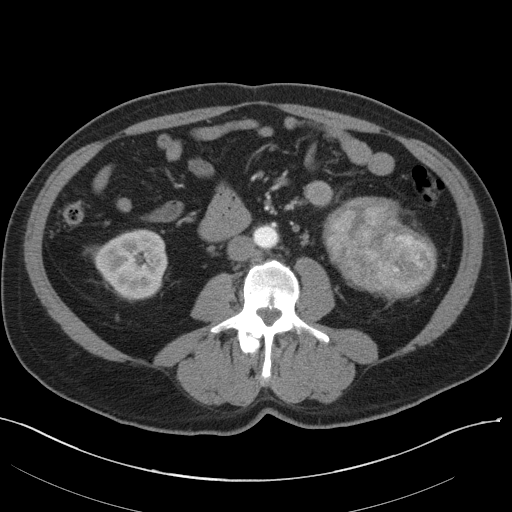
Picture 1: Axial slice of a contrast-enhanced CT, soft-tissue window (W 400, L 40).
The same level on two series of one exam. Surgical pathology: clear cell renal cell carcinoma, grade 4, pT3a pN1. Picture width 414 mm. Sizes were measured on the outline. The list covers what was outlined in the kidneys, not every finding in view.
- Outer part of the right renal cyst: 11 × 7 mm
- Right kidney: 60 × 58 mm, about 90 HU
- Mass in the left kidney: 98 × 75 mm, averaging 65 HU
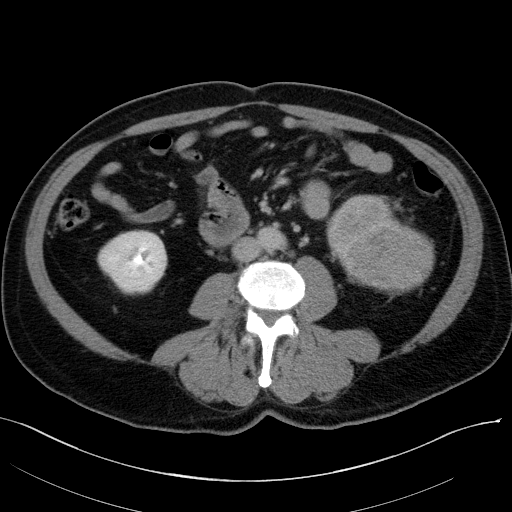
Picture 2: Delayed-phase CT, axial slice, soft-tissue window (W 350, L 50).
- Right kidney: 58 × 54 mm, about 130 HU
- Mass in the left kidney: 94 × 71 mm, mean 65 HU
The mass in the left kidney measures 65 HU on picture 1 and 65 HU on picture 2 (delayed phase).